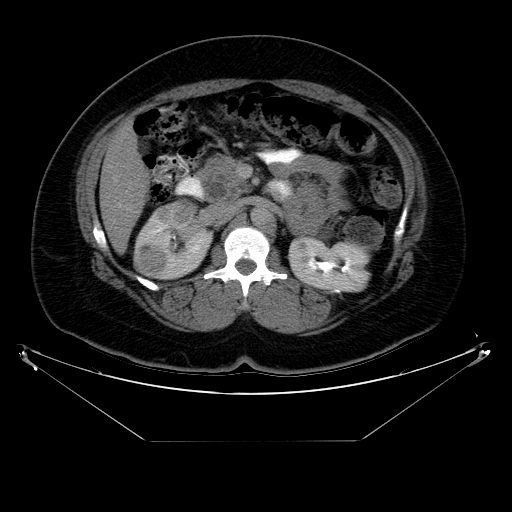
Picture 1: Axial slice of a contrast-enhanced CT, soft-tissue window (W 400, L 90).
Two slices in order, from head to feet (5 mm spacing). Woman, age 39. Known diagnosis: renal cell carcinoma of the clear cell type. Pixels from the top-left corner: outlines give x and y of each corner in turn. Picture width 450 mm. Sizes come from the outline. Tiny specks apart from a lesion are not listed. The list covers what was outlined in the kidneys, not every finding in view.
The picture shows the right kidney, mean 125 HU; <outline>175 201 182 201 183 204 192 207 212 237 205 257 194 270 176 279 160 280 143 275 139 271 156 273 162 270 166 264 166 255 158 249 149 247 140 254 135 264 133 254 140 230 156 209</outline>. Left kidney: 78 mm in long axis, mean 150 HU; <outline>310 237 329 246 347 241 363 246 371 256 366 266 371 274 367 287 356 292 330 291 300 281 289 264 290 243 295 238</outline>.
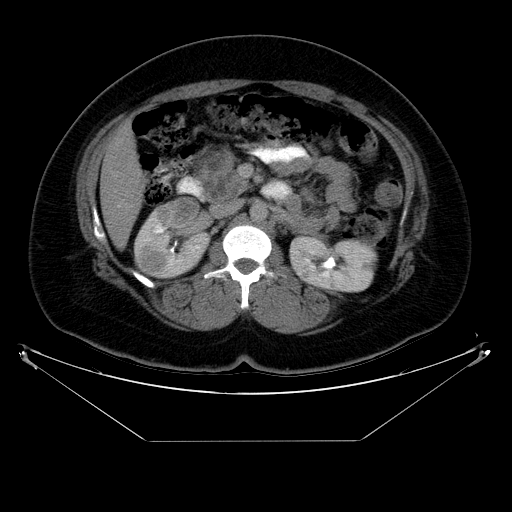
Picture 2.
The right kidney is seen (75 mm in long axis); <outline>180 198 190 201 180 200 173 213 173 224 182 227 190 222 191 213 197 211 196 216 208 242 200 261 191 270 170 278 151 276 137 267 134 258 134 244 145 220 155 207</outline>. The left kidney is seen (80 × 50 mm, about 140 HU); <outline>298 236 315 237 332 245 347 239 363 242 374 248 377 255 373 280 367 288 357 292 326 290 304 282 290 263 290 243</outline>.